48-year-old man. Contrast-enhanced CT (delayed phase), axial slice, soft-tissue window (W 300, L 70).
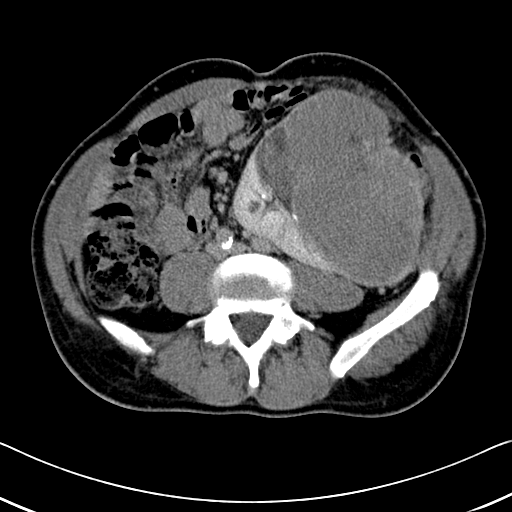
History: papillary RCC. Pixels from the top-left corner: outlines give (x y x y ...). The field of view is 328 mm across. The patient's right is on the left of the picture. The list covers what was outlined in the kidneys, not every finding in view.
- Left kidney: mean 125 HU; outline (255 149 256 171 262 185 286 206 305 244 319 257 328 271 291 258 246 231 235 218 232 206 234 193 243 167)
- Tumor in the left kidney: 134 × 90 mm, about 60 HU; outline (328 87 348 90 367 97 382 108 389 124 386 137 390 144 406 154 422 173 425 181 422 191 424 227 418 258 412 272 391 286 364 286 329 271 319 257 305 244 297 230 293 215 286 206 274 198 262 185 257 171 256 146 264 131 279 122 297 103)